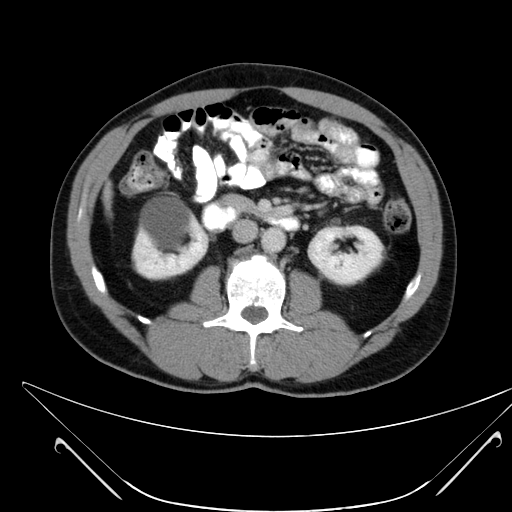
Picture 1: Axial slice of a contrast-enhanced CT (venous phase), soft-tissue window (W 350, L 50).
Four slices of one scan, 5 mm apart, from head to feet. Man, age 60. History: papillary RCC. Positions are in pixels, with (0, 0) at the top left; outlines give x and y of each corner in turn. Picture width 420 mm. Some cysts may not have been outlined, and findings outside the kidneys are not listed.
[{"finding": "right kidney", "details": "about 145 HU", "outline": "<outline>191 214 195 215 208 238 207 251 197 264 184 273 164 280 149 280 134 271 131 257 138 226 157 250 176 251 189 239 187 235</outline>"}, {"finding": "left kidney", "details": "6.5 cm in long axis", "outline": "<outline>327 226 363 226 376 233 385 249 385 259 362 282 343 286 330 282 308 258 309 242 317 230</outline>"}]
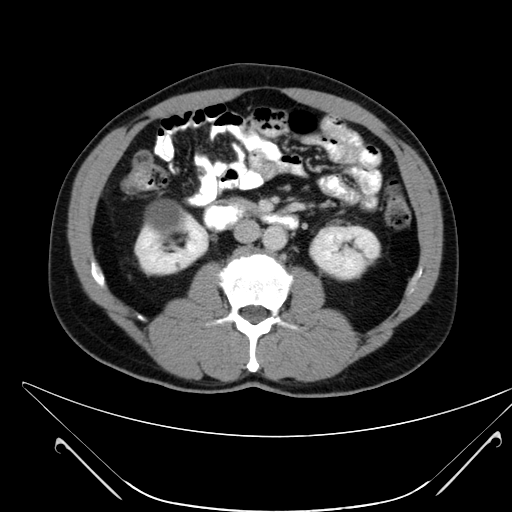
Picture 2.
[{"finding": "right kidney", "outline": "<outline>186 211 207 230 207 250 186 268 164 275 148 275 140 270 134 254 134 245 143 225 154 230 164 242 173 236 176 240 179 236 175 233 184 229</outline>"}, {"finding": "left kidney", "details": "5.9 cm in long axis", "outline": "<outline>356 225 370 230 379 242 379 256 354 280 340 281 319 269 309 254 315 234 326 226</outline>"}]
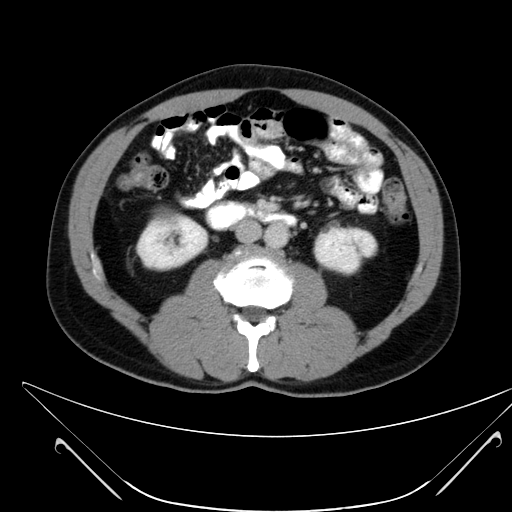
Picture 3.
[{"finding": "right kidney", "details": "6.2 cm in long axis", "outline": "<outline>180 213 196 220 207 231 206 249 193 259 171 270 156 271 145 268 135 251 137 240 150 219 174 225</outline>"}, {"finding": "left kidney", "details": "5.4 × 4.1 cm, about 150 HU", "outline": "<outline>350 226 367 230 377 241 378 250 354 274 347 276 329 271 319 265 313 253 315 238 319 231 325 233 330 227</outline>"}]
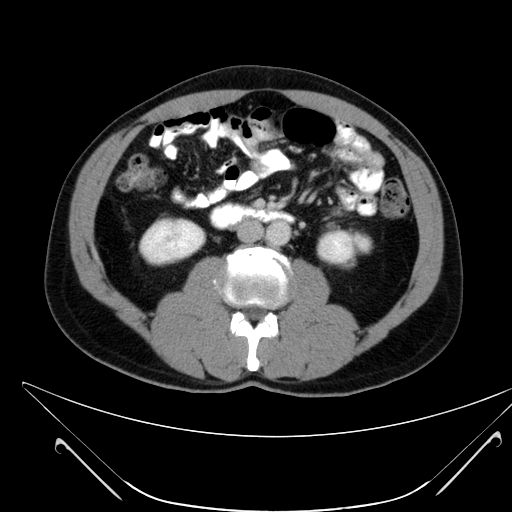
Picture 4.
[{"finding": "right kidney", "details": "5.7 × 3.8 cm, averaging 155 HU", "outline": "<outline>155 219 189 219 204 230 206 236 199 250 183 260 160 266 147 263 138 248 144 231</outline>"}, {"finding": "left kidney", "details": "4.8 cm in long axis", "outline": "<outline>339 229 357 230 372 239 372 248 368 253 357 255 355 266 347 269 320 260 317 256 316 245 323 233</outline>"}]